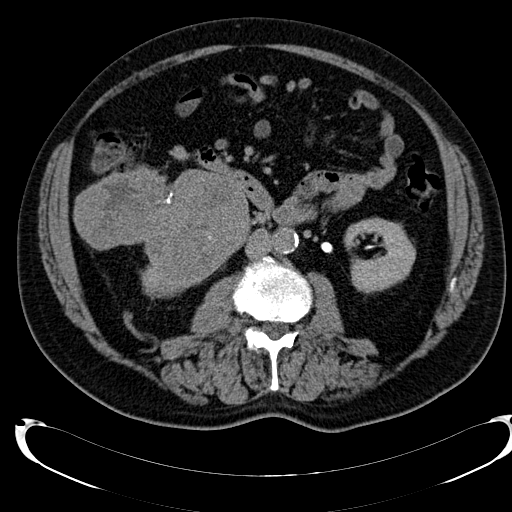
Picture 1: Delayed-phase CT, axial slice, soft-tissue window (W 360, L 60).
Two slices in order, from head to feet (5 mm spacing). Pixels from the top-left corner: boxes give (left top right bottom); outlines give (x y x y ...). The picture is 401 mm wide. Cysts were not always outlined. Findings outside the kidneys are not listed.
FINDINGS:
1. The right kidney is seen; outline (148 265 161 282 182 290 170 297 152 298 143 290 141 272).
2. The picture shows a right renal mass, 140 × 94 mm; outline (138 165 146 165 157 170 160 175 166 175 168 184 185 170 214 172 227 175 237 181 247 201 250 230 244 244 223 265 200 282 182 289 162 282 149 265 143 243 119 244 107 249 99 249 80 237 73 215 77 196 112 172 124 172).
3. The picture shows the left kidney (part 1 of 2), 9 × 5 mm; box (365 244 375 249).
4. Left kidney (part 2 of 2): 62 mm in long axis; outline (378 217 401 224 416 253 408 275 402 281 382 290 367 293 357 290 351 282 351 255 343 238 350 224 362 219).
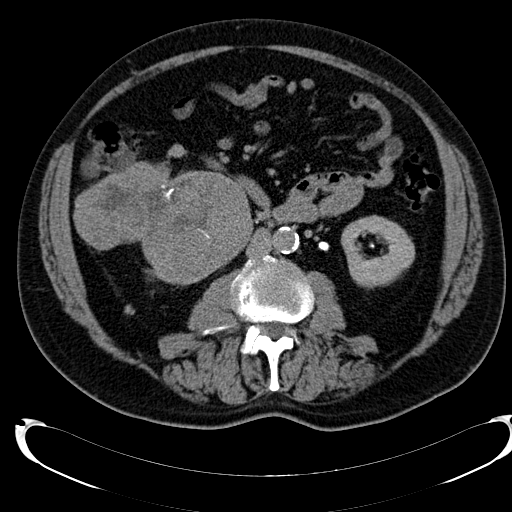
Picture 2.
FINDINGS:
1. Right kidney: box (150 273 156 278).
2. The picture shows a right renal mass, 142 mm in long axis; outline (136 162 153 165 163 163 169 168 170 178 186 171 219 172 237 182 245 192 253 227 248 241 237 256 206 277 182 285 165 282 153 275 138 241 119 243 107 249 98 249 80 236 75 224 75 201 81 192 106 175).
3. Left kidney (part 1 of 2): 5 × 4 mm; box (369 242 374 248).
4. The picture shows the left kidney (part 2 of 2), 61 mm in long axis; outline (377 215 396 222 405 230 414 245 415 256 409 268 393 282 367 288 358 285 352 279 341 236 350 222 362 217).
IMPRESSION: Tissue diagnosis of the right renal mass: clear cell renal cell carcinoma.